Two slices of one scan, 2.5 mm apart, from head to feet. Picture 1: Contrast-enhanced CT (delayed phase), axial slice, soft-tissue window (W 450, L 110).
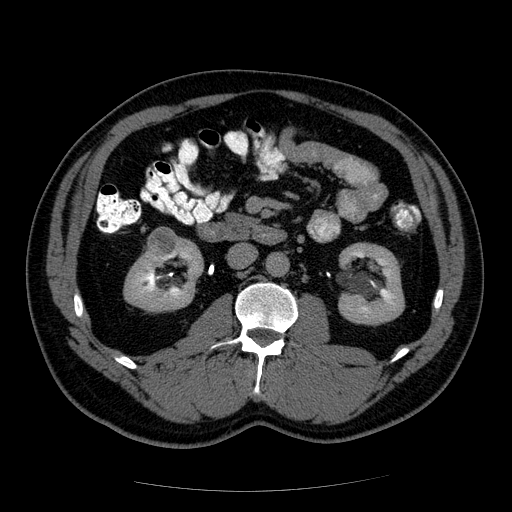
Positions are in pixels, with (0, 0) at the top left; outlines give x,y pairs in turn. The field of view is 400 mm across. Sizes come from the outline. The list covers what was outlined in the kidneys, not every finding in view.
| Finding | Details | Position |
|---|---|---|
| Mass in the right kidney | 2.6 × 2.4 cm, about 75 HU | outline (165,227,172,229,177,236,176,250,168,256,157,258,147,250,147,238,155,228) |
| Right kidney | 7.1 cm in long axis | outline (178,236,190,240,197,246,204,260,204,270,196,284,196,292,187,305,173,311,151,313,133,306,124,300,123,287,125,277,133,262,145,249,157,259,168,256,177,250) |
| Left renal cyst | 1.2 cm in long axis, mean 15 HU | outline (360,278,363,278,364,281,367,282,370,289,368,291,363,291,358,290,358,284) |
| Left kidney | 6.8 × 5.9 cm | outline (367,242,384,247,396,257,404,307,396,319,375,325,353,323,339,312,338,297,346,289,337,279,342,270,339,266,339,255,354,243) |
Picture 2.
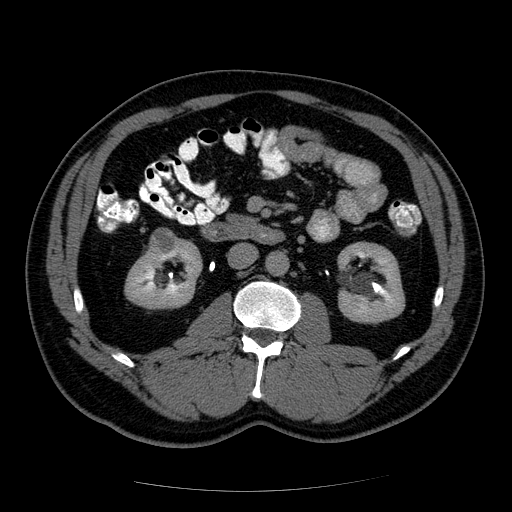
| Finding | Details | Position |
|---|---|---|
| Mass in the right kidney | 2.5 × 2.2 cm, averaging 75 HU | outline (157,228,168,228,176,236,176,245,174,251,167,255,157,256,149,251,148,245,150,236) |
| Right kidney | 6.9 × 5.3 cm | outline (177,237,191,241,197,247,203,268,193,297,188,303,173,309,149,310,126,299,124,285,128,272,148,248,157,257,167,256,174,251) |
| Left renal cyst | 1.5 cm in long axis, about 15 HU | outline (356,278,360,278,368,281,371,289,367,292,363,292,357,289) |
| Left kidney | 6.8 cm in long axis | outline (361,241,374,243,387,249,396,258,405,300,403,310,397,317,374,324,358,323,349,320,340,311,337,297,341,286,337,280,339,270,337,258,350,244) |
Pathology of the mass in the right kidney: clear cell renal cell carcinoma.